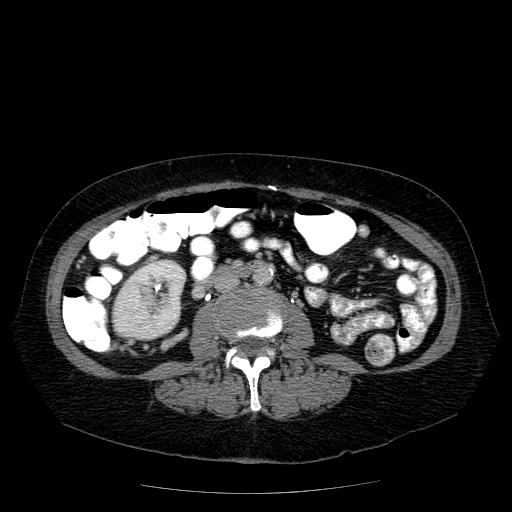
Delayed-phase CT, axial slice, soft-tissue window.
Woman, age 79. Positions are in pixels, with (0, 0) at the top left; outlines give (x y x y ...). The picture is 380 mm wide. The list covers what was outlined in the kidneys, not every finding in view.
[{"finding": "right kidney", "details": "6.9 cm in long axis", "outline": "(168 260 177 263 184 269 186 278 181 295 180 314 175 327 161 337 151 340 121 337 113 327 112 308 115 296 123 282 136 269 153 262)"}]